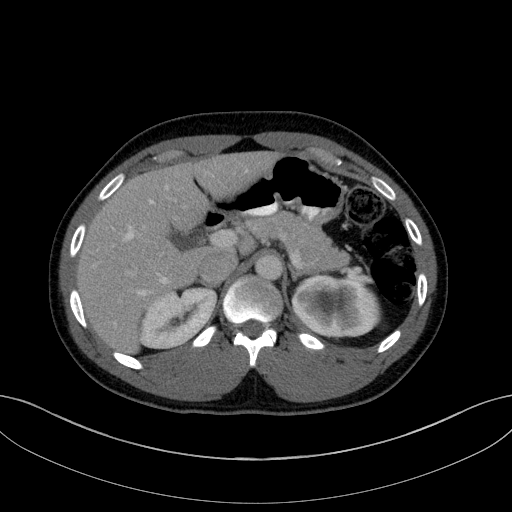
Picture 1: Contrast-enhanced CT (venous phase), axial slice, soft-tissue window (W 450, L 110), mean of 3 thin slices.
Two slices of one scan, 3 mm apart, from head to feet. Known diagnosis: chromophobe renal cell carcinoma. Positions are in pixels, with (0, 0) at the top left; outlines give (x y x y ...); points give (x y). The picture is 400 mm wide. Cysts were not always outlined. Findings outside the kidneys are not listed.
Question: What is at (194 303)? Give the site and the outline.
Answer: Right kidney, 70 × 40 mm, about 170 HU; outline (191 288 204 288 215 292 216 300 209 319 191 339 178 346 166 348 148 347 142 343 142 321 148 307 155 300 172 293 180 296).
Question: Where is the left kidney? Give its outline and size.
Answer: Outline (354 267 360 267 363 273 370 276 371 282 365 286 375 297 379 312 372 330 364 334 342 337 321 335 302 323 294 311 293 294 301 280 308 277 342 278), 70 mm in long axis.
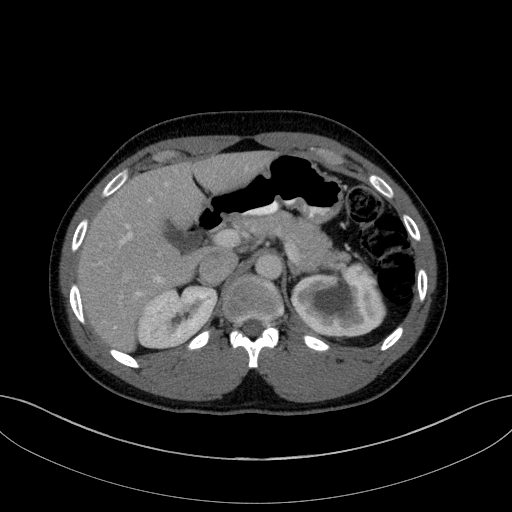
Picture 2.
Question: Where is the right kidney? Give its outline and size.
Answer: Outline (190 286 202 286 216 292 217 298 209 318 187 341 174 347 146 347 139 343 138 323 149 300 171 290 180 295), 72 × 42 mm, mean 175 HU.
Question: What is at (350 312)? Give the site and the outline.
Answer: Left kidney, 75 × 58 mm; outline (354 263 360 263 370 269 375 277 376 288 385 307 385 315 381 323 372 330 356 336 327 336 315 332 301 319 291 299 293 289 301 278 320 274 340 276).